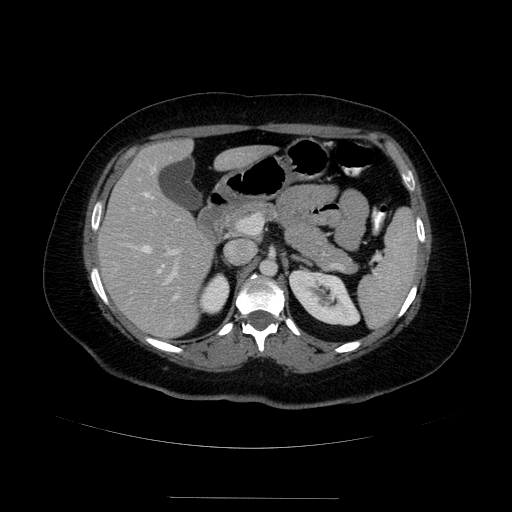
Picture 1: Axial slice of a contrast-enhanced CT, soft-tissue window (W 450, L 110).
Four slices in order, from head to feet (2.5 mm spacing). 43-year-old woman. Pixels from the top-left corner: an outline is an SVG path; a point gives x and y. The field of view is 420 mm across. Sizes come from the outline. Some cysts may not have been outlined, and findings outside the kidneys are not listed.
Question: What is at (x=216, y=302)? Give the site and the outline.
Answer: Right kidney, 36 × 22 mm, averaging 200 HU; outline M216 273H222L229 283L228 297L218 314L204 313L198 304L199 296L209 278Z.
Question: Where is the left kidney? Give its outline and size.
Answer: Outline M297 270H307L338 277L357 309L359 319L357 323L330 324L308 314L294 295L289 281L290 274Z, 69 × 39 mm.
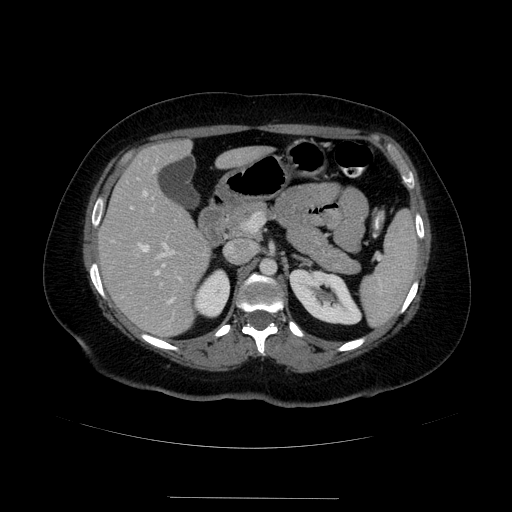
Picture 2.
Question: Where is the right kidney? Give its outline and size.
Answer: Outline M220 269L226 273L228 277L229 295L221 313L214 317H208L198 313L194 306V297L199 285L210 273Z, 41 mm in long axis, averaging 215 HU.
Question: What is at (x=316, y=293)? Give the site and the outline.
Answer: Left kidney, 69 × 39 mm; outline M301 269L338 275L346 283L361 315L360 319L354 324H341L316 318L296 297L290 283V273Z.
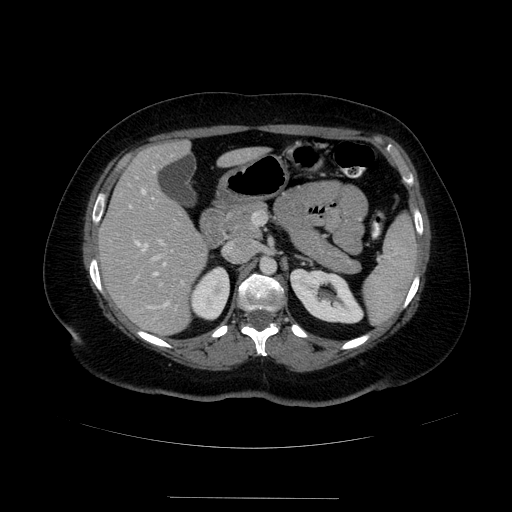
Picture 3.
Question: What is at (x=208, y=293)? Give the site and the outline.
Answer: Right kidney, 45 × 30 mm, about 210 HU; outline M220 267L226 271L229 277V294L220 314L216 318L209 320L193 313L190 297L200 277L210 270Z.
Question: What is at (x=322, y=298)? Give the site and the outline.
Answer: Left kidney, 69 mm in long axis; outline M295 269L319 270L341 276L361 308L362 317L354 323L322 320L310 314L294 293L290 280L291 273Z.
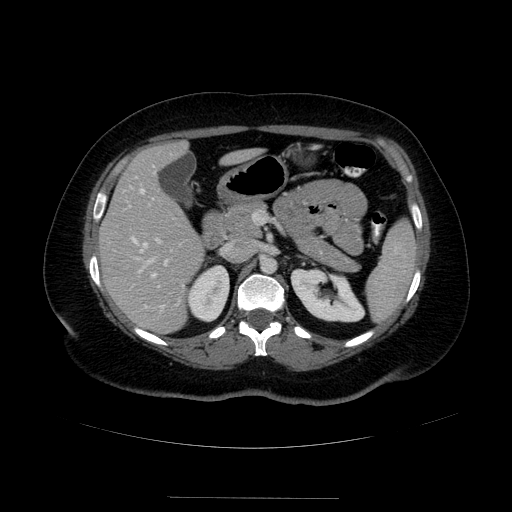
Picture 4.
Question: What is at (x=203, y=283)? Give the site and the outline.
Answer: Right kidney, 48 mm in long axis, mean 210 HU; outline M215 265H221L229 276V293L220 314L211 321H204L190 312L187 295L199 273Z.
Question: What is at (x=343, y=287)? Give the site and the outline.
Answer: Left kidney, 69 mm in long axis, mean 195 HU; outline M296 269H317L344 276L364 310L363 316L352 322L328 321L316 317L306 310L294 292L291 274Z.